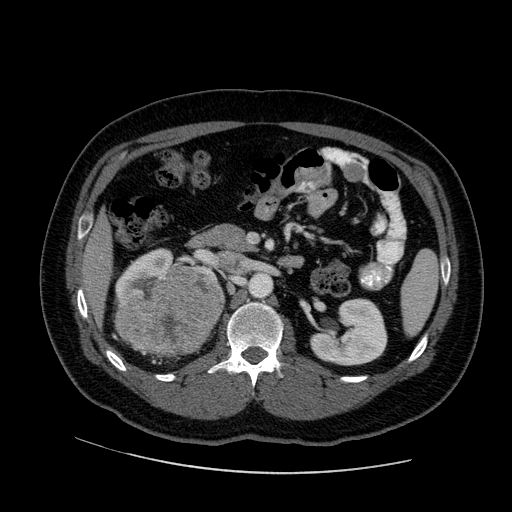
Contrast-enhanced CT, axial slice, soft-tissue window.
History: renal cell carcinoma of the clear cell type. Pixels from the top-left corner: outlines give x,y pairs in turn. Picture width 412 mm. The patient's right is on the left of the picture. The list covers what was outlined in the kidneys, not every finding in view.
[{"finding": "right kidney (part 1 of 2)", "outline": "(163,248,171,251,174,260,180,257,186,261,185,264,172,265,163,275,148,282,143,290,131,292,122,301,117,301,117,279,131,261,139,255)"}, {"finding": "right kidney (part 2 of 2)", "outline": "(189,263,211,268,217,280,210,275,201,272,197,268,188,265)"}, {"finding": "region outlined for the mass in the right kidney", "outline": "(184,264,197,268,218,282,224,296,224,308,209,336,197,351,173,357,143,353,132,349,117,334,114,320,117,302,123,301,131,292,143,290,148,282,163,275,173,265)"}, {"finding": "left kidney", "details": "63 mm in long axis", "outline": "(352,299,365,299,374,303,382,318,387,338,384,349,377,358,365,363,346,365,324,361,314,354,309,341,312,335,319,333,331,334,341,341,349,329,349,326,339,318,338,310,341,304)"}]